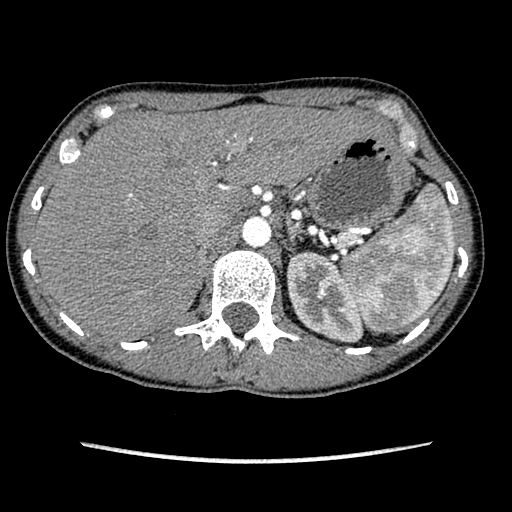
Axial slice of a contrast-enhanced CT (arterial phase), soft-tissue window (W 350, L 50).
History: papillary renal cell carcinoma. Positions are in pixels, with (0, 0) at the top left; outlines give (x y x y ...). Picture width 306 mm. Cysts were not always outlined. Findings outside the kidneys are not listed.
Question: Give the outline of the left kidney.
Answer: Outline (313 252 333 263 348 285 362 327 362 334 357 340 332 339 302 323 291 303 287 288 287 268 292 257 299 253), 6.3 cm in long axis.